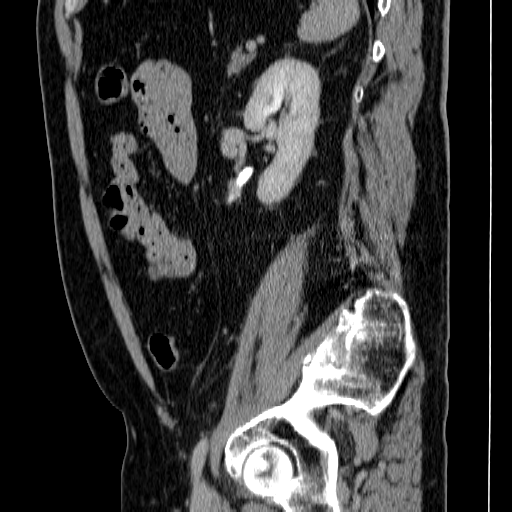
Sagittal reformat of a contrast-enhanced CT (delayed phase), soft-tissue window (W 350, L 50).
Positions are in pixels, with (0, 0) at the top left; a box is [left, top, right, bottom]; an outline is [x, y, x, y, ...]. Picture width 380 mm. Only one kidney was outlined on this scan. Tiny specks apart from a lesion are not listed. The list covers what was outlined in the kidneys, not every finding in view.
| Finding | Details | Position |
|---|---|---|
| Left kidney (part 1 of 3) | 6 × 4 mm | box [228, 181, 232, 188] |
| Left kidney (part 2 of 3) | 10 mm in long axis | box [235, 186, 242, 198] |
| Left kidney (part 3 of 3) | 113 × 56 mm | outline [293, 57, 308, 62, 318, 73, 319, 114, 312, 153, 296, 182, 284, 198, 268, 206, 258, 199, 256, 192, 259, 176, 274, 154, 265, 149, 267, 140, 255, 142, 250, 139, 253, 133, 245, 126, 243, 111, 253, 93, 255, 81, 269, 65, 278, 59] |